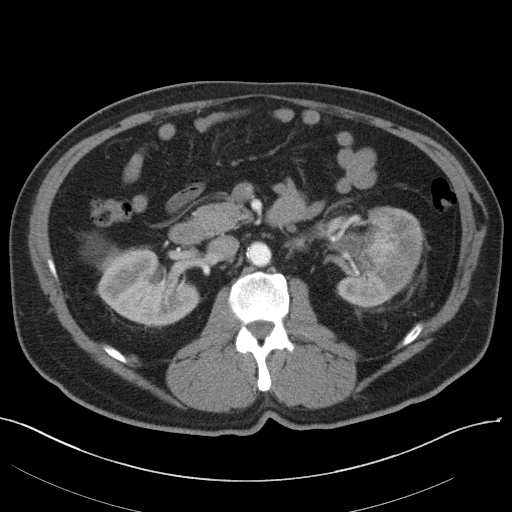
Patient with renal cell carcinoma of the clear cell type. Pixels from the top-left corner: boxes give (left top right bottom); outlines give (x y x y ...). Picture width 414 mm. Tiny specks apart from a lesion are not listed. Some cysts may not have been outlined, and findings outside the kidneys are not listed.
| Finding | Details | Position |
|---|---|---|
| Edge of the cyst in the middle part of the right kidney | 3.0 cm in long axis | outline (94 234 116 248 117 251 115 258 109 262 106 268 101 270 98 269 95 263 91 260 93 258 92 256 84 255 83 252 87 236) |
| Right kidney | 8.4 × 6.2 cm, mean 85 HU | outline (146 248 157 254 160 264 168 271 173 262 179 263 187 281 197 288 199 299 190 313 172 324 147 326 116 312 100 298 96 288 101 271 115 258 118 250) |
| Left renal mass (part 1 of 2) | 1.0 cm in long axis | box (338 217 347 227) |
| Left renal mass (part 2 of 2) | 6.9 cm in long axis, about 55 HU | outline (389 207 402 212 407 233 415 239 420 251 410 282 395 290 388 290 378 277 366 271 367 266 372 264 367 257 364 257 364 261 358 258 359 253 341 251 337 247 340 237 350 232 366 237 366 240 360 240 360 249 364 248 370 241 371 231 368 212 375 208) |
| Left kidney (part 1 of 3) | – | outline (366 220 369 224 368 227 370 230 369 241 364 248 361 249 361 240 362 239 366 240 367 237 359 236 357 234 363 234 367 230 367 225 359 224 362 221) |
| Left kidney (part 2 of 3) | averaging 75 HU | outline (340 252 359 253 358 259 364 261 367 257 371 263 367 266 366 271 378 277 389 290 404 287 390 300 370 307 361 307 344 300 337 290 340 279 346 275 340 266) |
| Left kidney (part 3 of 3) | – | outline (394 208 408 212 415 217 422 233 421 251 415 239 408 233 405 223 406 219 402 212) |
Contrast-enhanced CT, axial slice, soft-tissue window (W 400, L 40).